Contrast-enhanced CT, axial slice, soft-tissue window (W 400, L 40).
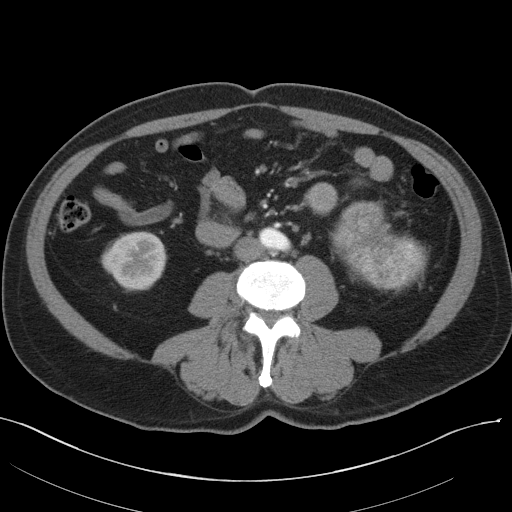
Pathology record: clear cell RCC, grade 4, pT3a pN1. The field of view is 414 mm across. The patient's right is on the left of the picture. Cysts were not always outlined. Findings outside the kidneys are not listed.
Right kidney: 53 × 48 mm, about 90 HU. Left renal mass: 84 × 55 mm, averaging 55 HU.